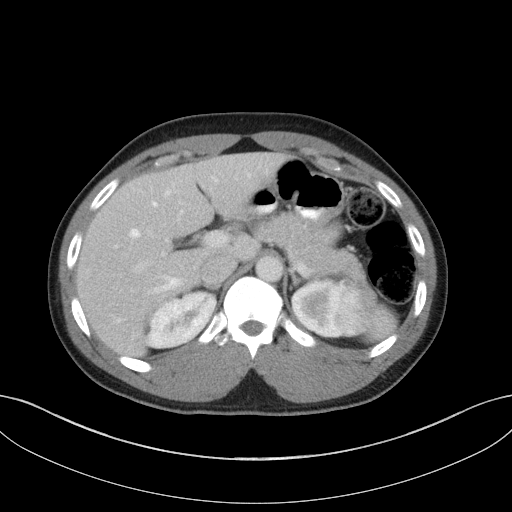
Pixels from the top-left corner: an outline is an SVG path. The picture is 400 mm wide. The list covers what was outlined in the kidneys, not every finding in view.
The right kidney is seen (66 × 37 mm); outline M199 290L215 296L214 310L204 328L194 338L175 347L148 346L149 321L162 303Z. Left kidney: 61 × 47 mm; outline M327 278L343 281L356 289L358 292L362 320L361 332L349 337H324L307 329L293 312L291 299L294 292L306 282L313 280Z.
Axial slice of a contrast-enhanced CT (venous phase), soft-tissue window.